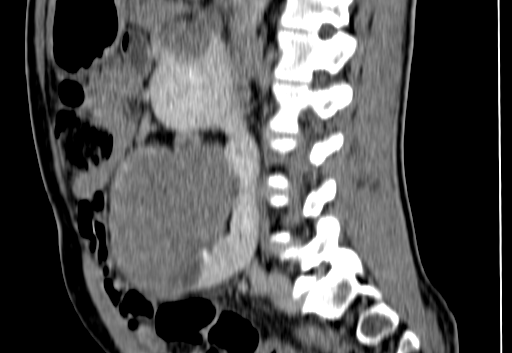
Sagittal reformat of a contrast-enhanced CT (delayed phase), soft-tissue window (W 300, L 70).
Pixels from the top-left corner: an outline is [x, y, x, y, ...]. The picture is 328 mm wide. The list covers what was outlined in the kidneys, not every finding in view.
- Edge of the left renal mass (part 1 of 2): 110 × 80 mm; outline [191, 140, 217, 143, 223, 148, 237, 180, 237, 191, 234, 205, 225, 222, 227, 231, 215, 241, 208, 259, 206, 276, 213, 286, 188, 292, 178, 300, 147, 300, 141, 293, 124, 281, 109, 255, 110, 237, 106, 228, 109, 214, 109, 188, 116, 170, 126, 154, 133, 150, 141, 149, 147, 145, 171, 148]
- Edge of the left renal mass (part 2 of 2): 38 mm in long axis; outline [185, 14, 190, 18, 205, 22, 211, 25, 215, 33, 211, 49, 196, 62, 177, 60, 170, 53, 160, 49, 157, 43, 157, 36, 165, 23]
- Left kidney: outline [215, 34, 218, 34, 237, 58, 246, 82, 240, 99, 247, 106, 248, 128, 259, 153, 255, 197, 259, 230, 258, 244, 251, 262, 232, 277, 214, 286, 206, 276, 215, 241, 224, 236, 231, 227, 238, 191, 235, 171, 224, 149, 227, 137, 224, 132, 214, 128, 175, 131, 163, 126, 151, 109, 147, 85, 160, 49, 177, 60, 196, 63, 211, 50]